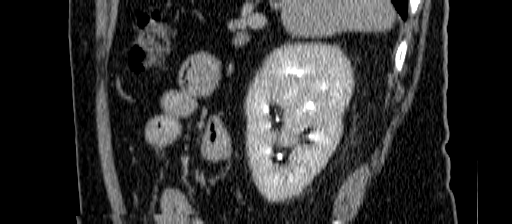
Contrast-enhanced CT (delayed phase), sagittal reformat, soft-tissue window (W 360, L 60).
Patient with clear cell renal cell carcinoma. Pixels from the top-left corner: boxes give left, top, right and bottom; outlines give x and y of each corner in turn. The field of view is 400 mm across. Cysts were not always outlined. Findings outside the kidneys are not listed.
The picture shows the left kidney, 133 mm in long axis, mean 130 HU; <outline>287 42 323 42 337 45 348 58 354 81 342 118 341 137 323 168 297 197 284 201 269 201 254 184 248 162 244 103 248 87 267 55</outline>. Outer part of the mass in the middle part of the left kidney: 9 mm in long axis; <box>318 119 328 130</box>.